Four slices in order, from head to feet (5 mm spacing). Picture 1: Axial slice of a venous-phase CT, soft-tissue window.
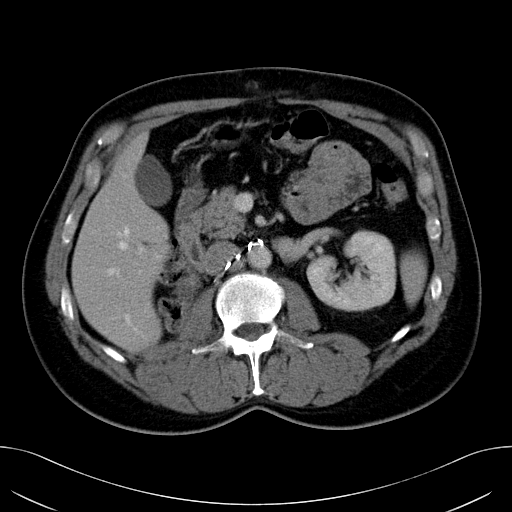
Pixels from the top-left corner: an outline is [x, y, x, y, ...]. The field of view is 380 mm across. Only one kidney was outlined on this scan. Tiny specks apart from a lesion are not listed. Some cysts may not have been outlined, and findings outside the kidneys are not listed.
[{"finding": "left kidney", "details": "69 × 55 mm", "outline": "[359, 230, 380, 233, 389, 239, 395, 258, 395, 288, 391, 299, 380, 306, 362, 311, 334, 308, 320, 301, 312, 290, 306, 274, 310, 259, 322, 251, 333, 256, 338, 263, 335, 269, 342, 270, 342, 275, 344, 277, 345, 270, 351, 273, 355, 268, 354, 265, 343, 254, 346, 239]"}]
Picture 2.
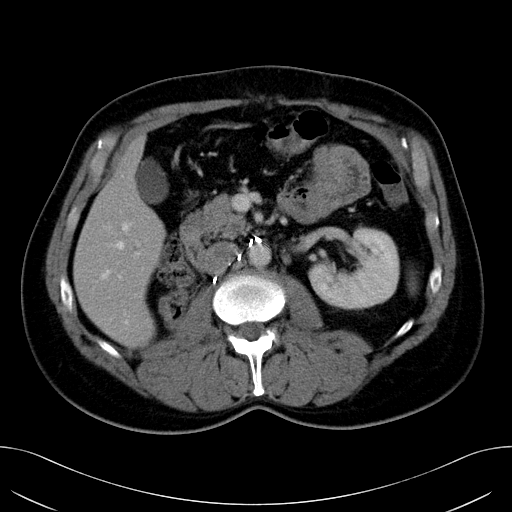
[{"finding": "left kidney", "details": "70 × 58 mm", "outline": "[358, 226, 382, 230, 393, 239, 399, 260, 399, 275, 393, 295, 381, 303, 360, 309, 336, 307, 320, 299, 308, 278, 308, 271, 313, 262, 325, 253, 338, 269, 345, 269, 351, 272, 354, 269, 353, 265, 356, 259, 346, 252, 340, 239, 347, 233, 352, 234]"}]
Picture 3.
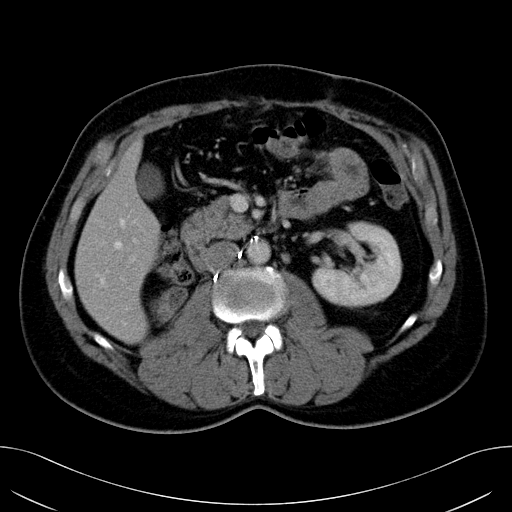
[{"finding": "left kidney", "details": "71 mm in long axis", "outline": "[367, 221, 385, 228, 393, 236, 401, 261, 400, 279, 387, 298, 375, 303, 350, 307, 332, 303, 314, 288, 312, 274, 324, 255, 331, 258, 336, 269, 341, 266, 354, 266, 356, 260, 346, 248, 345, 256, 335, 252, 335, 242, 348, 223]"}]
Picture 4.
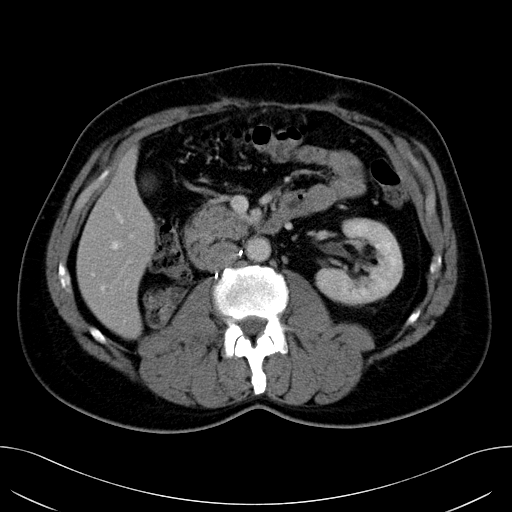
[{"finding": "left kidney", "details": "70 mm in long axis", "outline": "[355, 217, 368, 218, 382, 223, 394, 234, 401, 255, 402, 275, 396, 286, 383, 298, 359, 305, 334, 301, 318, 289, 315, 274, 321, 263, 328, 259, 337, 260, 352, 270, 360, 256, 353, 246, 343, 246, 351, 259, 326, 251, 330, 244, 345, 238, 342, 229, 343, 221]"}]